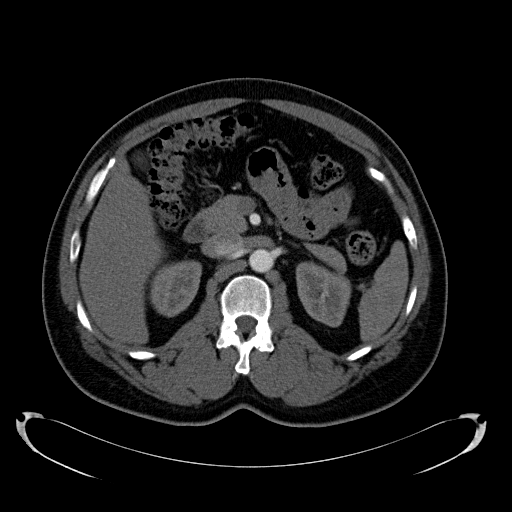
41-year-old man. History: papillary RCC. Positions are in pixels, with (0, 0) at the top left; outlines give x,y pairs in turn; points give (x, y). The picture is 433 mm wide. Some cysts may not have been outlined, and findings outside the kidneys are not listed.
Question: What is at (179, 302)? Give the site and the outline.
Answer: Right kidney, 55 mm in long axis, averaging 60 HU; outline (185,260,198,262,201,267,199,285,189,305,171,317,158,313,149,297,151,280,155,273,169,263).
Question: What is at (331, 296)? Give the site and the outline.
Answer: Left kidney, 63 mm in long axis, averaging 60 HU; outline (312,262,348,279,350,294,340,325,326,325,306,312,297,291,295,272,298,263).
Axial slice of a contrast-enhanced CT (arterial phase), soft-tissue window (W 450, L 110).